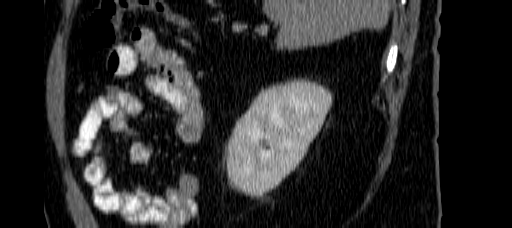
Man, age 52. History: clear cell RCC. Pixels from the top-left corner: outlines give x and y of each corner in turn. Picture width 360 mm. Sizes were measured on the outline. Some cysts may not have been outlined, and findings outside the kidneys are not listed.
FINDINGS: The left kidney is seen (97 × 54 mm, averaging 160 HU); <outline>292 78 320 82 332 94 331 106 298 166 277 187 260 198 252 198 231 187 225 158 228 139 238 118 260 90 275 82 286 82</outline>.
Sagittal reformat of a delayed-phase CT, soft-tissue window (W 450, L 110).